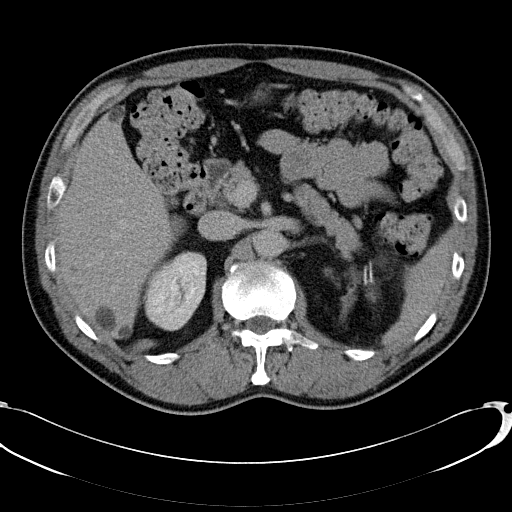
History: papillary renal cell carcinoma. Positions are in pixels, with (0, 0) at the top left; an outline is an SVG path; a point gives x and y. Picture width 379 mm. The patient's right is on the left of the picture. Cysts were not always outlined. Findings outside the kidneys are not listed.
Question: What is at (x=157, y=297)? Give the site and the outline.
Answer: Right kidney, 6.4 × 4.2 cm, mean 125 HU; outline M184 251L199 252L204 255L207 268L205 292L198 307L178 329L168 330L157 326L149 320L144 309V295L148 281L164 261Z.
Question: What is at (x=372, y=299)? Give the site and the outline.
Answer: Left kidney, 1.4 × 0.8 cm, averaging 15 HU; outline M372 283L376 292V298L374 301L370 300L366 296V284Z.
Delayed-phase CT, axial slice, soft-tissue window (W 360, L 60).